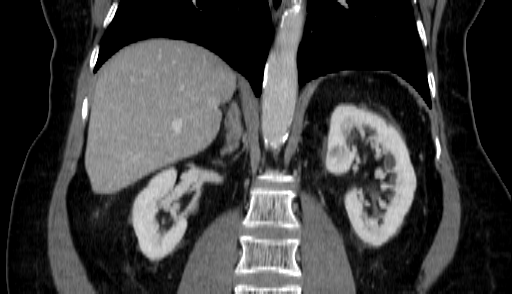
Contrast-enhanced CT, coronal reformat, soft-tissue window.
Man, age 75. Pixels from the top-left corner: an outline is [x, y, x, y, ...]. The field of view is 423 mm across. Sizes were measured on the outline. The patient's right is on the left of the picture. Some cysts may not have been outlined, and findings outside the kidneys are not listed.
Right kidney: 80 × 47 mm; outline [167, 167, 173, 167, 177, 173, 176, 183, 182, 174, 184, 177, 184, 193, 180, 201, 182, 208, 189, 212, 187, 225, 174, 251, 160, 260, 152, 260, 144, 256, 138, 245, 132, 223, 133, 201, 156, 173]. The picture shows the left kidney, outline [341, 103, 352, 103, 361, 109, 377, 112, 396, 127, 408, 149, 408, 157, 416, 177, 413, 199, 398, 232, 376, 248, 362, 241, 353, 229, 344, 205, 344, 198, 347, 190, 354, 185, 364, 190, 364, 197, 370, 201, 366, 189, 373, 188, 378, 191, 380, 189, 380, 180, 375, 177, 375, 170, 383, 167, 387, 170, 393, 168, 396, 158, 388, 151, 376, 159, 369, 143, 365, 144, 357, 138, 354, 141, 360, 162, 357, 171, 351, 169, 336, 175, 328, 171, 325, 165, 330, 116]. The picture shows a cyst in the left kidney, 15 mm in long axis; outline [389, 152, 393, 155, 395, 159, 395, 165, 393, 168, 390, 169, 385, 168, 383, 162, 383, 155].